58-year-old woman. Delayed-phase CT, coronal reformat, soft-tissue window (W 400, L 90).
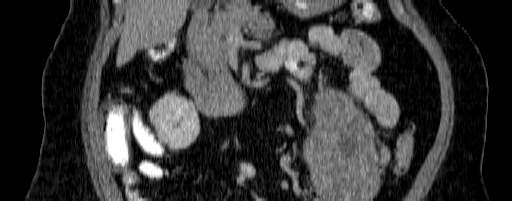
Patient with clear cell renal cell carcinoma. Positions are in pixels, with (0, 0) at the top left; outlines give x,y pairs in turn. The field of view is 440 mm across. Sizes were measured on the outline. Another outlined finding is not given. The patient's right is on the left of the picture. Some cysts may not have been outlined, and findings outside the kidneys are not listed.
FINDINGS: The right kidney is seen (51 × 42 mm); outline (174,91,193,101,199,120,199,132,194,141,187,147,172,150,158,139,148,115,150,108,166,93).